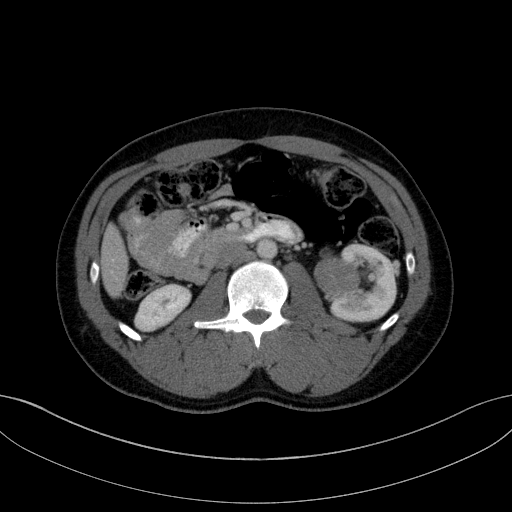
TECHNIQUE: Axial slice of a venous-phase CT, soft-tissue window (W 450, L 110), mean of 3 thin slices.
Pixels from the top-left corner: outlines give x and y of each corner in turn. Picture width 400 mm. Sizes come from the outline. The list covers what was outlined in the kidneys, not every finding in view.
FINDINGS:
1. The picture shows the right kidney, 52 mm in long axis, about 190 HU; <outline>171 283 189 289 191 295 189 302 169 323 152 331 141 331 135 328 133 321 139 304 150 292</outline>.
2. The picture shows a mass in the left kidney, 39 mm in long axis, about 75 HU; <outline>329 252 351 263 358 272 360 280 358 287 348 297 327 300 316 283 314 276 315 267 317 262</outline>.
3. The picture shows the left kidney, 64 × 55 mm; <outline>352 243 377 249 391 259 396 273 394 303 383 316 369 322 343 320 333 316 329 308 328 301 348 298 359 287 361 279 357 269 339 256 345 246</outline>.
IMPRESSION: The mass in the left kidney proved to be chromophobe RCC.